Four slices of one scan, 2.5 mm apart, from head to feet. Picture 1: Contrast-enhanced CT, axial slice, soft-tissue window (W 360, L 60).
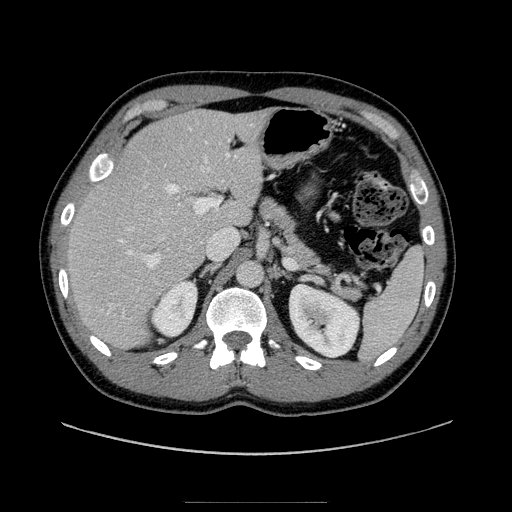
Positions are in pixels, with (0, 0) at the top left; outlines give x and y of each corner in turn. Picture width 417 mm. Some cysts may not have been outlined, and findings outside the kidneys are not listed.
The picture shows the right kidney, 50 × 32 mm, averaging 165 HU; <outline>183 281 191 281 197 289 192 320 179 335 166 336 153 326 151 320 152 311 160 298 171 286</outline>. Left kidney: 69 mm in long axis; <outline>302 284 341 298 357 311 358 330 349 351 335 357 325 356 297 336 288 309 288 299 294 286</outline>.
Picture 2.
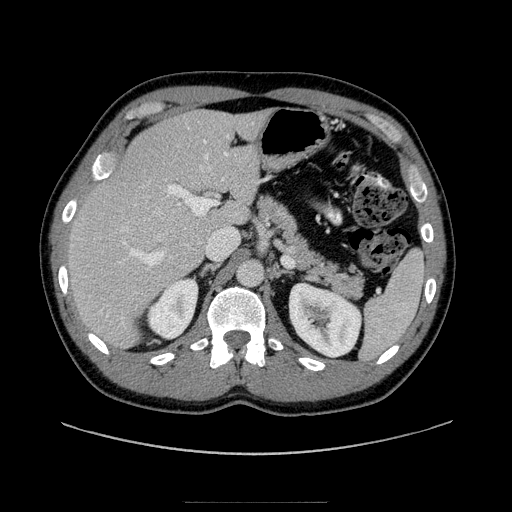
Right kidney: 55 mm in long axis, mean 165 HU; <outline>192 278 198 287 192 319 179 336 170 339 162 338 148 327 148 309 171 284</outline>. The picture shows the left kidney, 71 mm in long axis; <outline>305 283 329 290 351 301 359 309 360 328 354 346 347 353 333 357 321 354 297 334 288 310 292 286</outline>.
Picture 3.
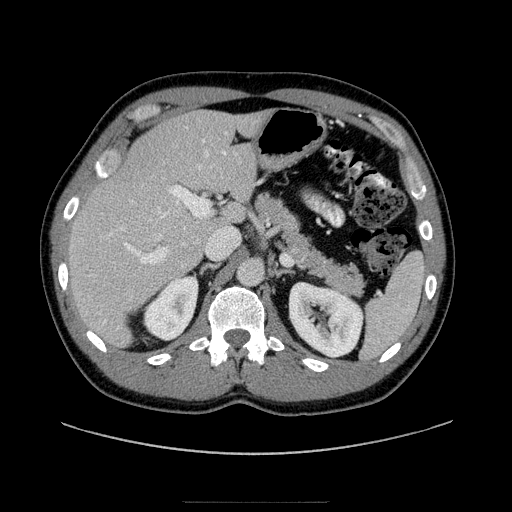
The right kidney is seen (59 mm in long axis, mean 165 HU); <outline>186 276 195 277 198 285 192 319 184 331 170 340 164 340 146 331 143 321 146 305 170 281</outline>. The left kidney is seen (72 mm in long axis); <outline>298 282 305 282 332 289 354 300 361 309 363 318 361 330 353 350 346 354 333 357 321 354 299 337 288 313 288 299 292 286</outline>.
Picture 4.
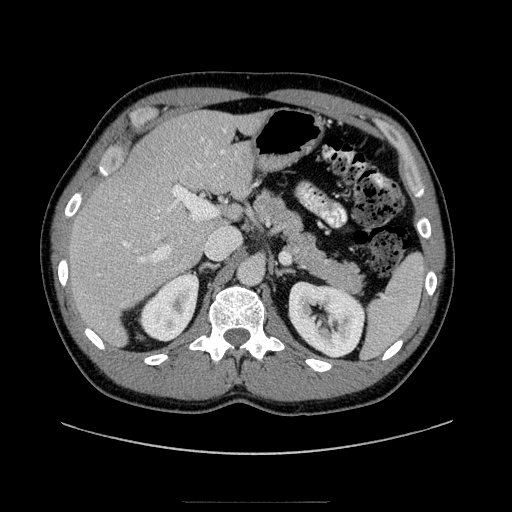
Right kidney: 63 × 39 mm, averaging 165 HU; <outline>183 274 195 274 198 280 196 302 192 318 185 329 168 341 150 337 139 321 146 301 170 280</outline>. Left kidney: 72 mm in long axis; <outline>299 282 331 286 358 299 364 310 364 322 359 340 350 353 330 356 303 340 288 315 291 286</outline>.